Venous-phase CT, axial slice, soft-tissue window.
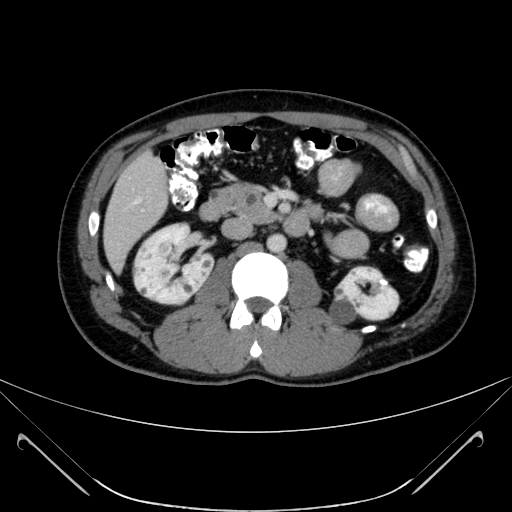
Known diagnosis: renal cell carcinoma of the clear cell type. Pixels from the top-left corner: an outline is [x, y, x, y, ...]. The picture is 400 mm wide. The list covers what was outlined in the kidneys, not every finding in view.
FINDINGS:
1. The picture shows the right kidney, 67 mm in long axis; outline [184, 222, 196, 236, 197, 244, 182, 253, 181, 264, 199, 250, 212, 255, 213, 266, 202, 287, 183, 304, 164, 304, 148, 299, 136, 291, 133, 284, 135, 254, 142, 241, 157, 229].
2. The left kidney is seen (52 mm in long axis); outline [369, 266, 378, 269, 396, 290, 399, 301, 396, 311, 389, 317, 382, 320, 369, 320, 357, 315, 356, 308, 359, 304, 347, 296, 334, 299, 336, 285, 352, 268].